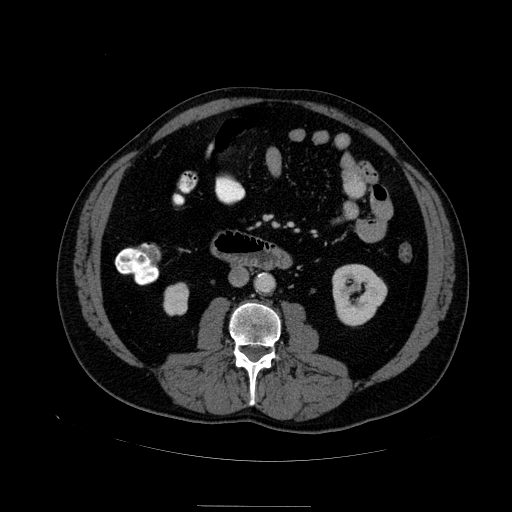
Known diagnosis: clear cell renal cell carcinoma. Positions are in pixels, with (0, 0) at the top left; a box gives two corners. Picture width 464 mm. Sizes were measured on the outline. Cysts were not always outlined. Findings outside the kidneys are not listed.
[{"finding": "right kidney", "details": "33 × 23 mm, about 165 HU", "box": "x1=163 y1=282 x2=189 y2=315"}, {"finding": "left kidney", "details": "58 mm in long axis", "box": "x1=332 y1=264 x2=387 y2=326"}]
Axial slice of a contrast-enhanced CT, soft-tissue window (W 450, L 110).